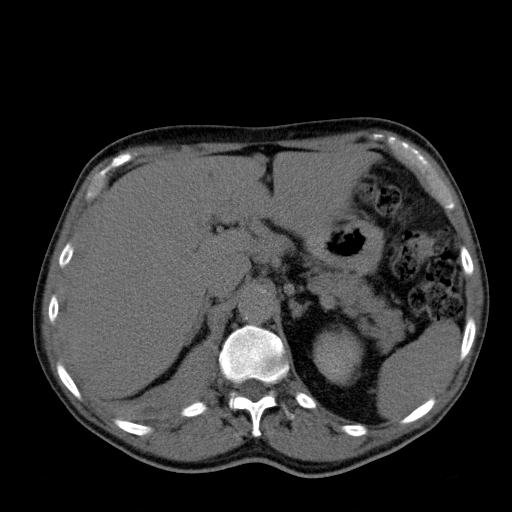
Axial slice of a delayed-phase CT, soft-tissue window (W 400, L 90).
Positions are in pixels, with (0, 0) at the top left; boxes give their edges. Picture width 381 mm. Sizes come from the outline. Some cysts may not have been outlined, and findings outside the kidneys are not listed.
- Left kidney: 45 × 39 mm, averaging 65 HU; box (left=312, top=327, right=363, bottom=385)